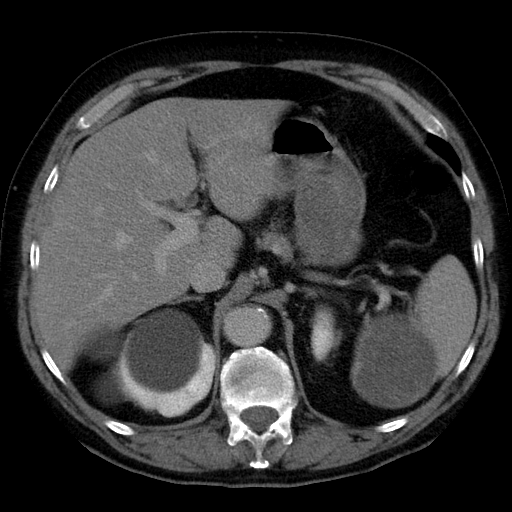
Picture 1: Delayed-phase CT, axial slice, soft-tissue window (W 450, L 110).
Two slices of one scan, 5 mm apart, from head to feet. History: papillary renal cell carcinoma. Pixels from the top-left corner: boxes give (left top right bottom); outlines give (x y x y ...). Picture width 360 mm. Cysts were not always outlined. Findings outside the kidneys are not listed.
FINDINGS:
1. The picture shows the right kidney, about 180 HU; outline (203 339 210 343 215 361 208 394 186 414 165 417 145 411 126 399 121 379 111 370 112 363 124 352 128 373 135 383 151 391 173 392 186 386 198 370).
2. The picture shows the left kidney, 40 × 22 mm; outline (325 306 332 309 335 327 340 331 341 337 336 349 325 361 318 362 310 350 311 320 316 308).
3. Mass in the left kidney: 69 × 63 mm, about 35 HU; outline (389 312 405 314 417 324 434 349 438 372 426 396 409 405 398 407 370 403 357 393 350 376 355 342 365 319).
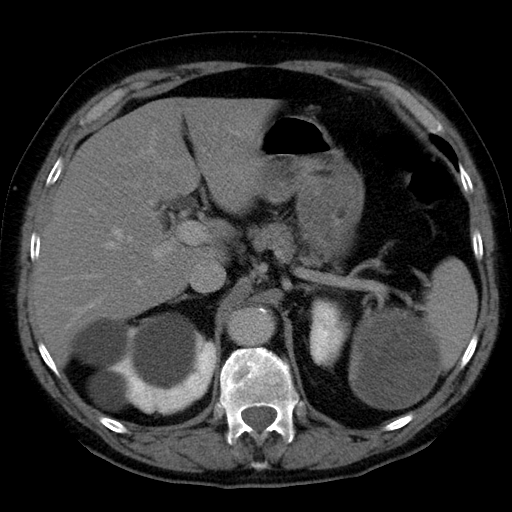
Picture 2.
FINDINGS:
1. The picture shows the right kidney (part 1 of 2), 8 mm in long axis; box (130 325 134 335).
2. The right kidney (part 2 of 2) is seen (about 185 HU); outline (196 331 212 341 217 361 209 386 201 398 186 409 168 415 147 414 128 403 127 378 112 368 128 353 133 372 139 379 152 387 169 389 181 384 195 370).
3. Left kidney: 50 × 30 mm; outline (317 298 338 302 350 321 349 335 340 356 329 368 312 361 308 348 310 307 312 301).
4. A mass in the left kidney is seen (74 × 68 mm, about 35 HU); outline (386 306 413 310 426 322 435 338 441 371 427 396 400 409 372 406 355 396 349 383 348 369 354 328 366 310).